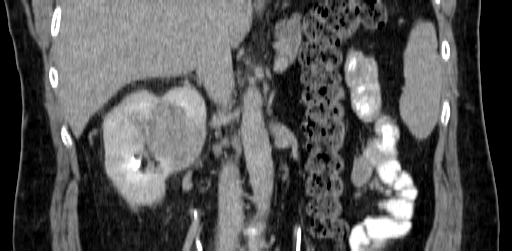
Delayed-phase CT, coronal reformat, soft-tissue window.
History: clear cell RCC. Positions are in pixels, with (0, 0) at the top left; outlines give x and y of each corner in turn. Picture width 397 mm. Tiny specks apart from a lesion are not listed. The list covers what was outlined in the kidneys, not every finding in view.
| Finding | Details | Position |
|---|---|---|
| Right kidney | – | <outline>189 84 204 100 205 117 193 106 190 93 180 89 178 95 163 97 150 109 147 118 124 132 120 141 128 150 141 151 145 146 165 169 179 171 166 180 163 199 158 205 138 208 128 205 104 170 102 123 105 113 134 90 149 90 161 96 172 87</outline> |
| Region outlined for the mass in the right kidney | – | <outline>180 90 186 90 190 94 193 106 202 113 205 120 205 136 200 153 190 166 179 170 168 170 162 166 145 146 140 150 130 150 124 147 121 140 126 129 147 118 150 110 163 97 178 95</outline> |